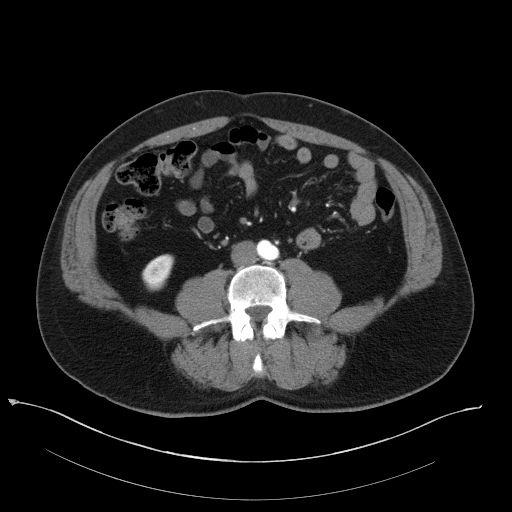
Picture 1: Axial slice of a contrast-enhanced CT (arterial phase), soft-tissue window (W 400, L 50).
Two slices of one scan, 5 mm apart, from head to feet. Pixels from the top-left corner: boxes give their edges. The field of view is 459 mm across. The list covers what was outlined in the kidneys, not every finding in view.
The picture shows the right kidney, 38 × 24 mm; box (left=141, top=254, right=174, bottom=290).
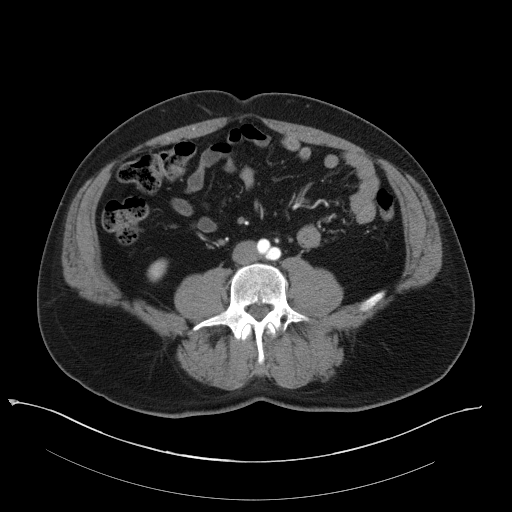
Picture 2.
The picture shows the right kidney, 24 × 15 mm; box (left=146, top=259, right=167, bottom=282).